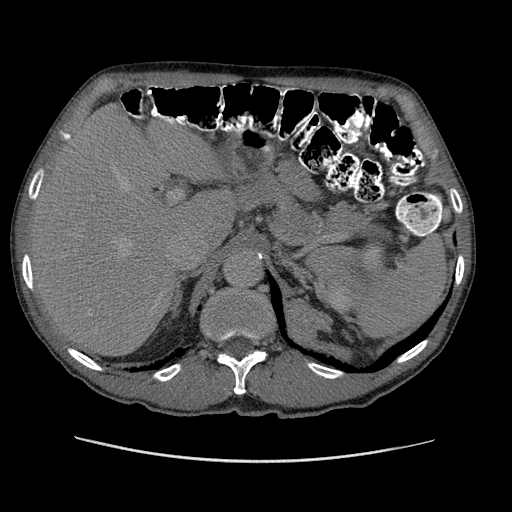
Contrast-enhanced CT (delayed phase), axial slice, soft-tissue window (W 450, L 110).
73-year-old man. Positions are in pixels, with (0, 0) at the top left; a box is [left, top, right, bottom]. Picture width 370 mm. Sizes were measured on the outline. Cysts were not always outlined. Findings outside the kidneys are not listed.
The left kidney (part 1 of 2) is seen (2.0 × 1.5 cm, about 115 HU); box [328, 284, 350, 310]. The left kidney (part 2 of 2) is seen (2.1 cm in long axis); box [364, 243, 384, 266].